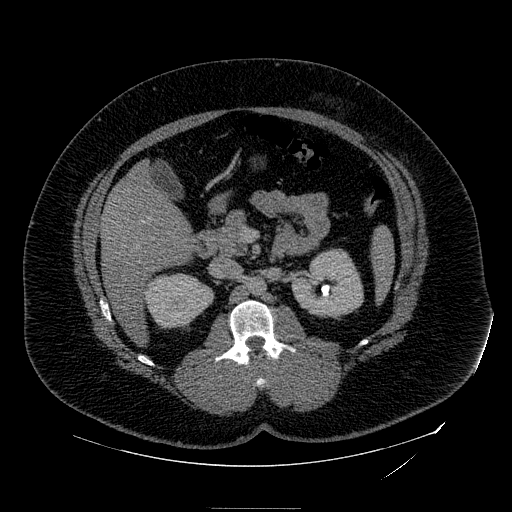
Picture 1: Axial slice of a contrast-enhanced CT, soft-tissue window (W 400, L 90).
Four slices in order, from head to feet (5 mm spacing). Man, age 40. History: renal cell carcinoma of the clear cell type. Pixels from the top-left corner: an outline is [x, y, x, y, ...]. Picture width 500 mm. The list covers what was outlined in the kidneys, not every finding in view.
[{"finding": "right kidney", "details": "68 × 55 mm", "outline": "[161, 274, 190, 274, 211, 287, 213, 291, 213, 301, 188, 326, 183, 327, 160, 328, 148, 312, 145, 301, 144, 292, 147, 283]"}, {"finding": "left kidney", "details": "73 × 70 mm", "outline": "[332, 248, 341, 248, 349, 254, 359, 273, 363, 291, 361, 306, 336, 318, 317, 316, 300, 306, 291, 286, 292, 279, 300, 271, 308, 269, 313, 257]"}]
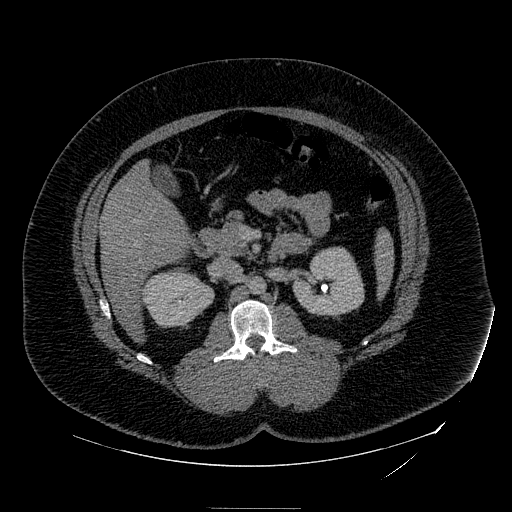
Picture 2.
[{"finding": "right kidney", "details": "71 × 58 mm", "outline": "[176, 267, 183, 267, 213, 289, 213, 302, 185, 326, 158, 326, 142, 300, 142, 290, 150, 276]"}, {"finding": "left kidney", "details": "73 × 67 mm", "outline": "[328, 247, 343, 247, 353, 257, 359, 270, 364, 291, 362, 303, 356, 309, 335, 317, 318, 316, 308, 312, 300, 305, 294, 295, 293, 280, 302, 270, 309, 270, 310, 261, 317, 251]"}]
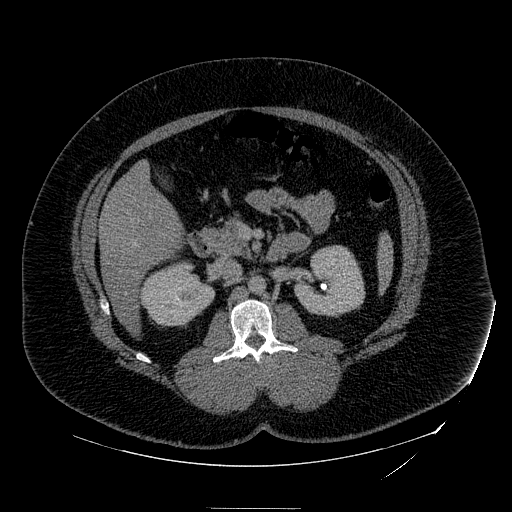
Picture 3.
[{"finding": "right kidney", "details": "73 × 62 mm", "outline": "[181, 261, 190, 262, 193, 266, 192, 272, 213, 287, 213, 300, 186, 325, 161, 326, 148, 317, 142, 306, 141, 287, 146, 277, 155, 271]"}, {"finding": "left kidney", "details": "74 × 66 mm", "outline": "[332, 245, 346, 247, 353, 254, 361, 270, 365, 292, 359, 308, 338, 316, 309, 312, 300, 303, 293, 288, 303, 270, 310, 269, 312, 254]"}]
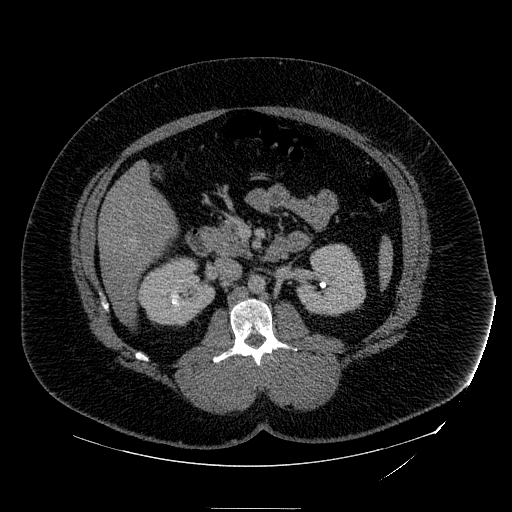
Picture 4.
[{"finding": "right kidney", "details": "76 × 68 mm", "outline": "[175, 257, 196, 259, 198, 265, 196, 274, 201, 279, 206, 278, 215, 292, 211, 303, 182, 326, 162, 325, 151, 321, 138, 301, 138, 289, 146, 274]"}, {"finding": "left kidney", "details": "76 × 66 mm", "outline": "[328, 244, 344, 244, 351, 248, 362, 268, 365, 298, 359, 308, 337, 316, 309, 312, 297, 296, 296, 289, 303, 270, 311, 269, 310, 255]"}]